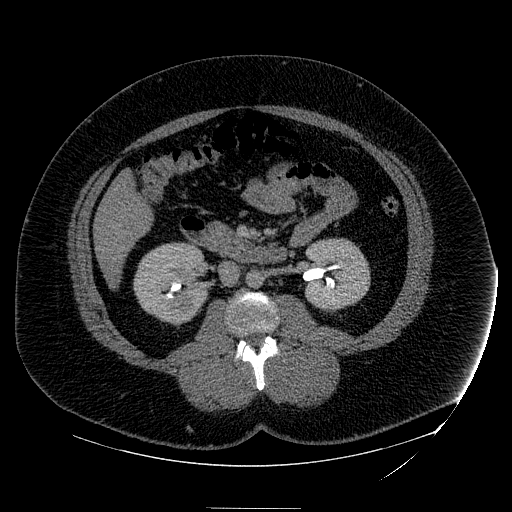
Contrast-enhanced CT, axial slice, soft-tissue window (W 400, L 90).
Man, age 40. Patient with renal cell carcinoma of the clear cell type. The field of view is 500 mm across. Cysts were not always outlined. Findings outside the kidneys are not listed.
| Finding | Details |
|---|---|
| Right kidney | 8.2 cm in long axis, about 120 HU |
| Outer part of the right renal mass | 2.7 × 2.1 cm |
| Left kidney | 7.4 × 6.7 cm, averaging 150 HU |